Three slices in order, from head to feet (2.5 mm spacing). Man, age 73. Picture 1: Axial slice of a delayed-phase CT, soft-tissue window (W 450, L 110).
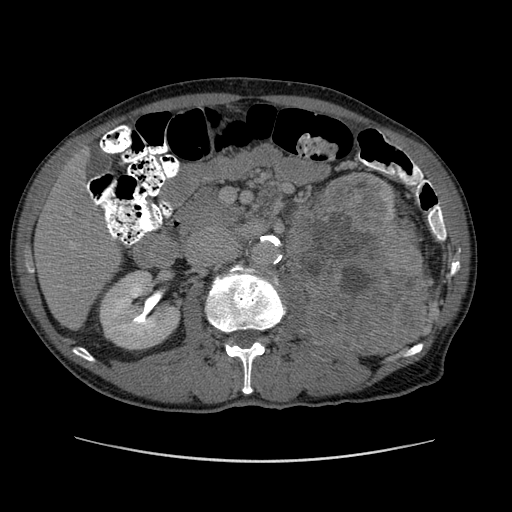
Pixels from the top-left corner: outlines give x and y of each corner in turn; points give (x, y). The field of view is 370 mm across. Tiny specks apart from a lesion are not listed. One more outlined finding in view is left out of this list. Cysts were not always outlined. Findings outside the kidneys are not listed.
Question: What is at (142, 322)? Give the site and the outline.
Answer: Right kidney, 59 × 59 mm, about 175 HU; <outline>137 270 146 271 157 281 155 288 160 287 163 291 163 300 169 301 179 309 180 319 161 343 144 349 130 350 115 345 105 337 100 320 100 303 105 293 120 278</outline>.
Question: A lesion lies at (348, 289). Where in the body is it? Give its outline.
Answer: Mass in the left kidney, 135 mm in long axis, mean 75 HU; <outline>352 172 373 174 390 189 396 215 411 219 422 238 419 245 430 288 428 327 412 343 384 355 361 355 313 344 306 326 306 294 300 281 289 269 290 256 286 236 295 203 311 202 330 181</outline>.
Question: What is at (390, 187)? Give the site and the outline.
Answer: Left kidney; <outline>379 177 381 178 382 180 385 181 391 188 393 195 393 203 393 198 390 187 386 185 385 182 380 180</outline>.
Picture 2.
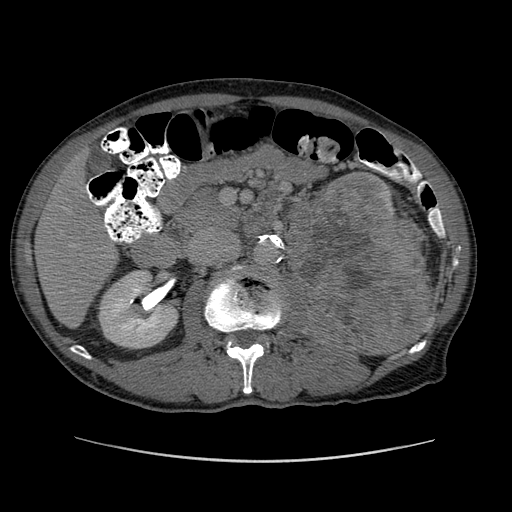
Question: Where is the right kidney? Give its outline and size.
Answer: <outline>145 270 153 275 165 295 165 299 175 306 179 316 173 329 156 345 139 349 121 347 107 339 98 316 100 301 117 279 132 271</outline>, 59 × 58 mm, averaging 195 HU.
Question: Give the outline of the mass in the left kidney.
Answer: <outline>355 171 371 173 380 177 389 188 396 215 411 218 427 237 422 252 426 257 426 270 432 286 431 320 428 328 413 343 386 355 360 354 313 341 309 334 306 313 308 304 304 287 289 266 289 246 285 237 289 223 285 215 290 206 291 199 295 197 307 200 316 195 336 178</outline>, 137 × 112 mm, about 75 HU.
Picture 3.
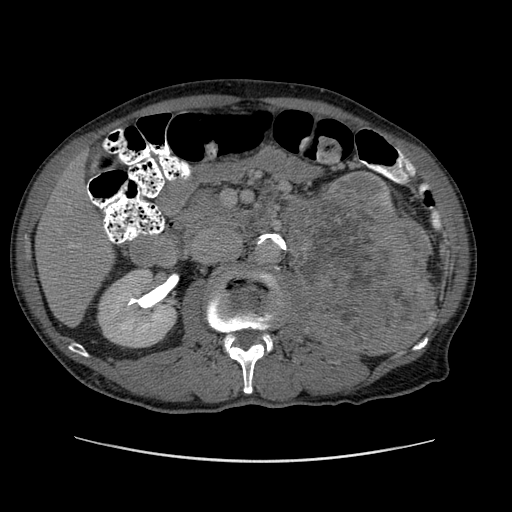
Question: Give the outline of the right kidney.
Answer: <outline>137 269 152 272 160 290 175 309 176 318 157 344 132 348 117 345 104 337 97 317 100 299 108 287</outline>, 59 × 56 mm, averaging 200 HU.
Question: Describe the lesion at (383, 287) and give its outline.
Answer: Mass in the left kidney, 141 × 111 mm, averaging 75 HU; <outline>356 171 372 173 385 182 397 214 410 217 426 230 432 248 426 268 434 286 435 302 428 328 407 348 373 356 325 344 311 336 308 305 302 282 292 268 290 247 286 236 287 228 281 216 286 196 311 197 336 178</outline>.
Tissue diagnosis of the mass in the left kidney: clear cell RCC.